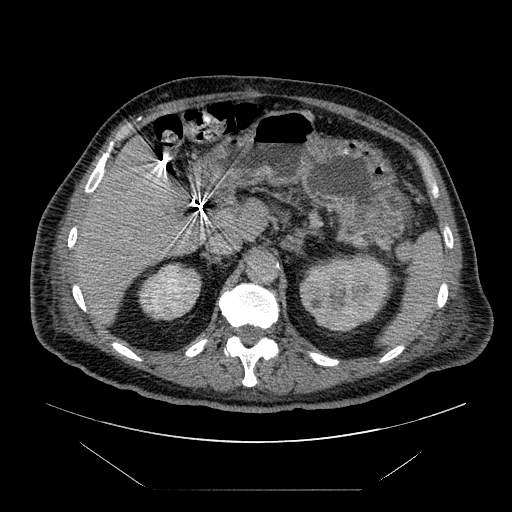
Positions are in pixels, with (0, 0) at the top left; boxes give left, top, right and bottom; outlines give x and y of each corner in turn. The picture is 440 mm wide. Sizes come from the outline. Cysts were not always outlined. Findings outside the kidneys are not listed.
- Right kidney: 59 mm in long axis, mean 115 HU; <outline>179 263 194 268 200 275 202 283 195 303 180 317 168 320 151 318 142 310 137 293 149 275 165 264</outline>
- Left renal cyst: 9 × 9 mm, averaging 30 HU; <box>311 299 320 307</box>
- Left kidney: 80 mm in long axis, mean 90 HU; <outline>367 255 387 266 390 276 390 290 386 303 371 320 349 331 336 332 318 325 302 304 299 285 306 271 313 265 325 264 335 259</outline>
Axial slice of a contrast-enhanced CT, soft-tissue window (W 360, L 60).